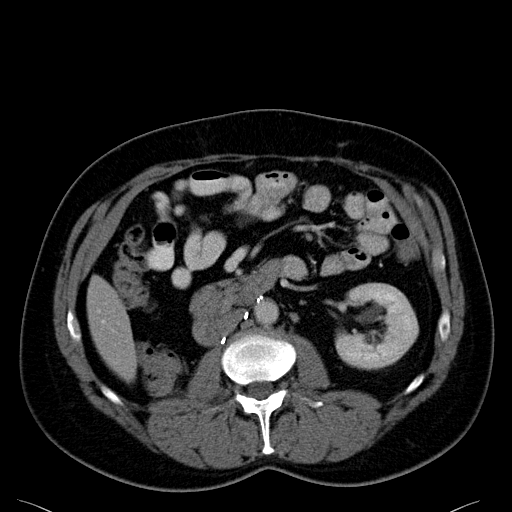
Picture 1: Axial slice of a contrast-enhanced CT (venous phase), soft-tissue window.
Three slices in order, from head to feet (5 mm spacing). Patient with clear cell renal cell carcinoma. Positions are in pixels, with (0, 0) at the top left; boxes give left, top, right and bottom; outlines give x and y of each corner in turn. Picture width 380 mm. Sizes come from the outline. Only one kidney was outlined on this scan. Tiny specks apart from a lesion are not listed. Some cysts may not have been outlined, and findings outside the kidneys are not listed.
FINDINGS: The left kidney is seen (68 mm in long axis); <outline>365 283 385 283 399 289 409 302 418 325 416 339 398 361 388 366 370 370 350 366 336 352 336 329 343 328 350 332 356 329 364 333 370 330 381 331 384 326 380 320 356 319 373 304 347 305 347 293</outline>.
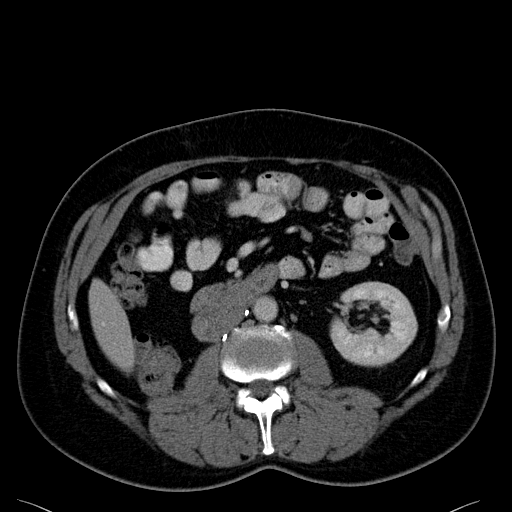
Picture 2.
FINDINGS:
1. The picture shows the left kidney (part 1 of 2), 66 × 64 mm; <outline>369 281 387 283 399 289 408 300 417 324 413 341 398 358 382 366 370 367 344 359 333 346 329 334 329 324 333 315 341 315 341 295 354 285</outline>.
2. Left kidney (part 2 of 2): 8 × 6 mm; <box>371 313 379 322</box>.
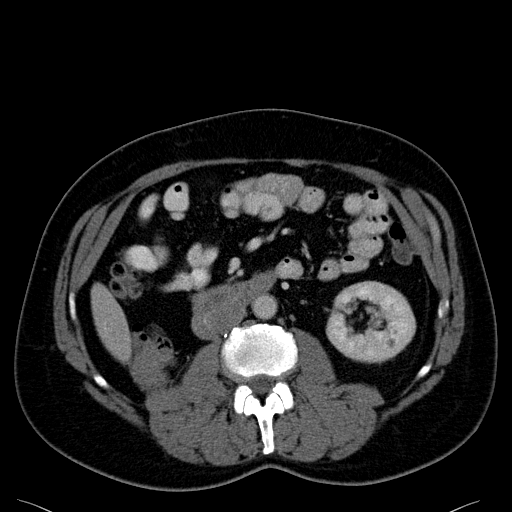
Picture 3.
FINDINGS:
1. Left kidney: 68 × 62 mm; <outline>376 281 395 288 406 299 415 320 411 340 396 355 380 363 356 361 345 356 331 344 325 332 335 295 358 282</outline>.
2. The picture shows a left renal mass, 7 × 6 mm; <box>387 339 394 347</box>.